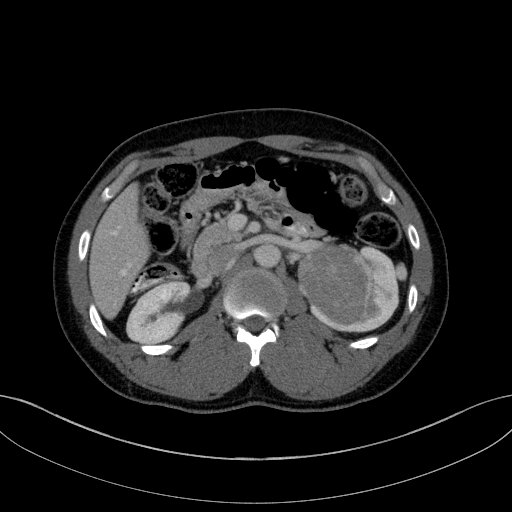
Picture 1: Venous-phase CT, axial slice, soft-tissue window (W 450, L 110), mean of 3 thin slices.
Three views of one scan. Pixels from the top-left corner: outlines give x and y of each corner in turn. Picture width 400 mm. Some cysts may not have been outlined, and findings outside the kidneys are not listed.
- Right kidney: 6.1 × 4.0 cm; <outline>185 282 188 291 177 305 184 318 175 335 156 343 141 343 130 339 126 325 136 300 161 283</outline>
- Mass in the left kidney: 6.5 × 5.2 cm, about 85 HU; <outline>324 244 348 246 355 253 365 276 367 293 364 310 355 321 343 322 325 314 301 292 298 277 300 261 306 254</outline>
- Left kidney: about 160 HU; <outline>366 246 383 252 394 264 398 287 396 309 386 323 364 332 341 331 319 321 311 313 309 302 325 314 343 323 359 318 366 305 367 280 356 254 349 247 358 250</outline>
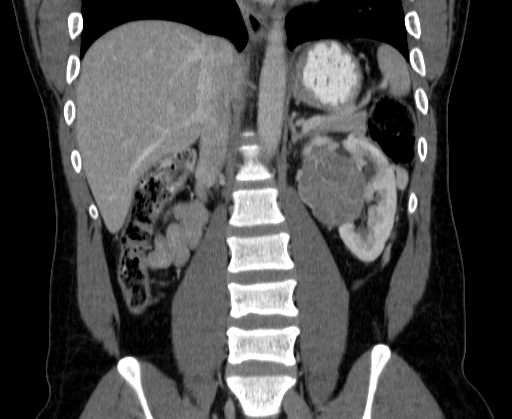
Picture 2: Coronal reformat of a contrast-enhanced CT (venous phase), soft-tissue window (W 450, L 110).
- Mass in the left kidney: 6.5 × 5.3 cm, averaging 80 HU; <outline>318 147 348 155 358 164 365 179 363 205 359 217 351 222 329 228 301 199 297 176 302 163</outline>
- Left kidney: <outline>315 136 328 136 339 141 350 136 370 138 395 165 395 220 383 250 372 262 363 262 355 258 341 240 336 227 353 220 356 226 362 220 358 218 364 205 364 174 358 163 348 155 329 150 324 146 318 147 310 158 303 160 301 153 303 145</outline>
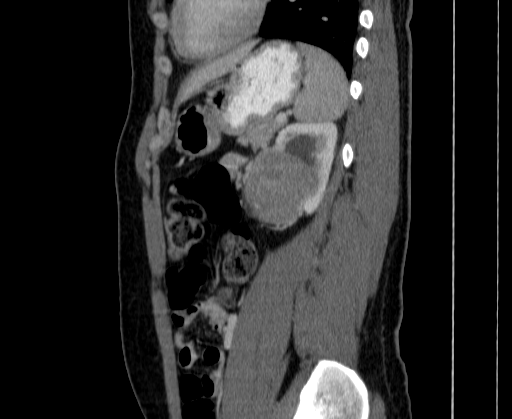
Picture 3: Venous-phase CT, sagittal reformat, soft-tissue window (W 450, L 110).
- Mass in the left kidney: 6.6 cm in long axis, averaging 80 HU; <outline>267 147 297 156 313 170 316 182 315 189 302 201 300 217 294 223 282 230 278 230 273 224 264 223 252 216 243 195 244 179 249 164 258 151</outline>
- Left kidney: <outline>332 122 336 124 337 138 323 196 314 212 302 216 303 201 315 190 317 184 313 170 302 159 308 158 309 141 305 135 295 138 286 145 288 154 272 146 278 132 288 124</outline>
Over the whole scan the mass in the left kidney measures 6.6 × 5.3 cm across and 6.5 cm from top to bottom, about 94 mL.
Tissue diagnosis of the mass in the left kidney: chromophobe RCC.